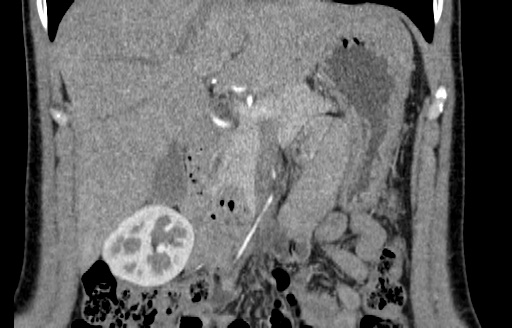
TECHNIQUE: Coronal reformat of a contrast-enhanced CT (arterial phase), soft-tissue window.
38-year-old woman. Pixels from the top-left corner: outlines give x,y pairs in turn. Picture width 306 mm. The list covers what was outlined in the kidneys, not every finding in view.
FINDINGS: The right kidney is seen (5.7 × 4.8 cm); outline (161,203,186,216,192,226,193,243,185,266,167,283,144,289,113,276,102,258,102,245,120,221,145,205).